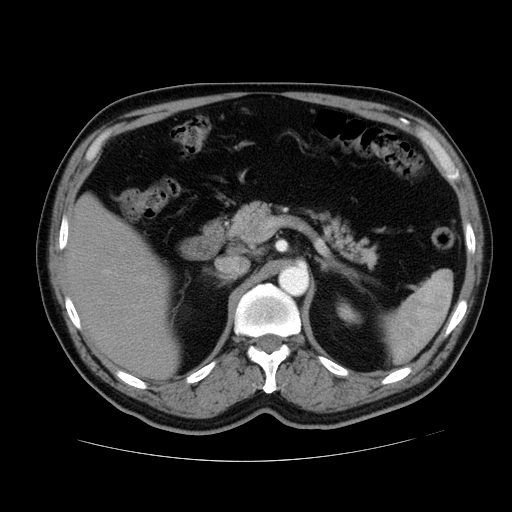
Picture 1: Contrast-enhanced CT, axial slice, soft-tissue window (W 350, L 50).
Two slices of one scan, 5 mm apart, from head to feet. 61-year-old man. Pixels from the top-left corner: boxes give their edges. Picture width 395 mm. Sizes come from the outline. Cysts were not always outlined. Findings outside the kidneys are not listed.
[{"finding": "left kidney", "details": "24 × 14 mm, averaging 50 HU", "box": "(left=336, top=299, right=361, bottom=323)"}]
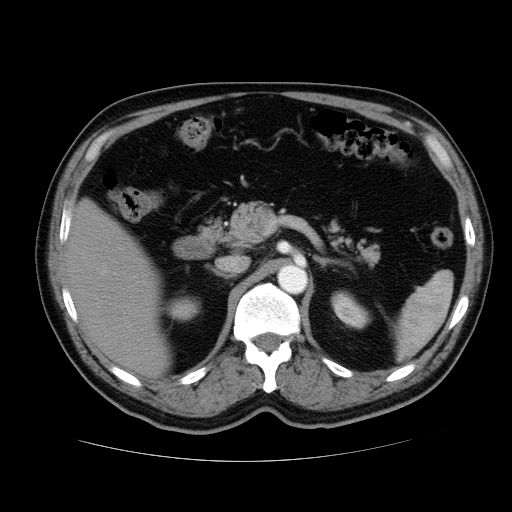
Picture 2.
[{"finding": "right kidney", "details": "27 × 19 mm, about 50 HU", "box": "(left=166, top=297, right=199, bottom=321)"}, {"finding": "left kidney", "details": "36 mm in long axis, about 95 HU", "box": "(left=331, top=291, right=369, bottom=328)"}]